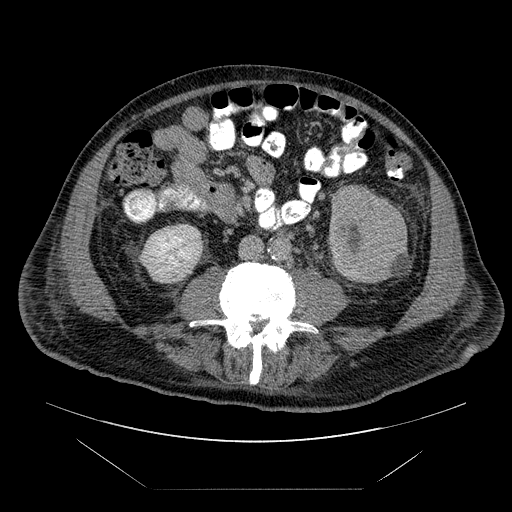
Contrast-enhanced CT, axial slice, soft-tissue window (W 360, L 60).
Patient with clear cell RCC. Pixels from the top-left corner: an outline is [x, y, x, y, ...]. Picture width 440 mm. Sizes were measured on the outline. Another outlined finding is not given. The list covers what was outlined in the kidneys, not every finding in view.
[{"finding": "right kidney", "details": "60 × 49 mm", "outline": "[188, 223, 195, 226, 201, 233, 203, 245, 201, 257, 192, 273, 185, 279, 171, 284, 154, 282, 138, 259, 143, 244, 148, 235, 155, 230, 169, 224]"}, {"finding": "left kidney", "outline": "[331, 217, 333, 240, 342, 275, 333, 263, 328, 240]"}, {"finding": "left renal cyst", "details": "96 × 70 mm", "outline": "[351, 184, 366, 186, 375, 194, 387, 198, 401, 213, 407, 229, 407, 251, 412, 260, 408, 275, 401, 279, 388, 277, 374, 284, 356, 282, 343, 275, 334, 240, 331, 201, 340, 187]"}]